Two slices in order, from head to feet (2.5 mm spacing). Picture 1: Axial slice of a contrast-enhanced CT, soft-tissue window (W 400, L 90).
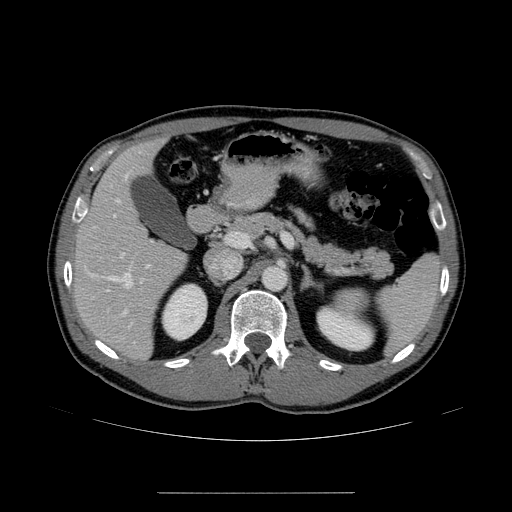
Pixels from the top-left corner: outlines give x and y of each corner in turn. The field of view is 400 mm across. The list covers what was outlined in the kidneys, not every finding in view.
- Right kidney: 4.8 × 3.5 cm; <outline>184 283 195 283 203 288 207 300 204 323 190 337 177 341 165 334 160 320 161 312 177 287</outline>
- Left kidney: 5.1 × 2.8 cm; <outline>328 304 372 324 374 339 372 346 357 351 331 343 318 328 316 314 318 308</outline>
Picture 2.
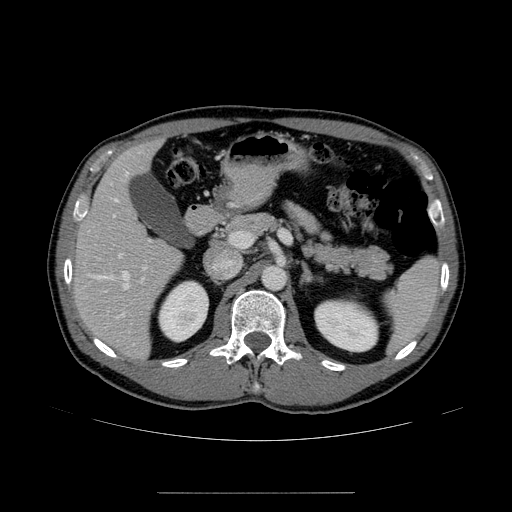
- Right kidney: 5.1 × 3.7 cm; <outline>189 279 197 281 204 287 208 299 204 323 187 339 174 342 159 328 159 307 178 283</outline>
- Left kidney: 5.6 cm in long axis; <outline>339 299 354 301 368 308 378 325 378 338 375 345 368 350 357 352 331 344 316 326 314 311 316 305 324 300</outline>